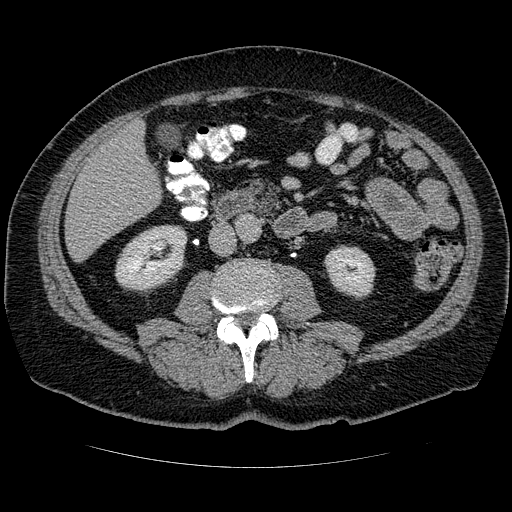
Picture 1: Delayed-phase CT, axial slice, soft-tissue window.
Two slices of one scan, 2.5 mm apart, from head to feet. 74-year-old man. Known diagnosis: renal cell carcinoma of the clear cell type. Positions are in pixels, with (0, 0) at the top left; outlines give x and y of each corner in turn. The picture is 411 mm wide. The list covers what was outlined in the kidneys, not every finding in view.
Right kidney: 6.8 cm in long axis; <outline>165 224 180 226 185 230 187 240 183 263 173 277 147 291 129 290 119 284 115 276 116 263 121 249 135 235 153 226</outline>. The left kidney is seen (4.8 × 3.8 cm); <outline>343 245 357 247 368 254 375 268 373 289 369 295 358 299 335 290 328 277 323 263 325 256 331 249</outline>.
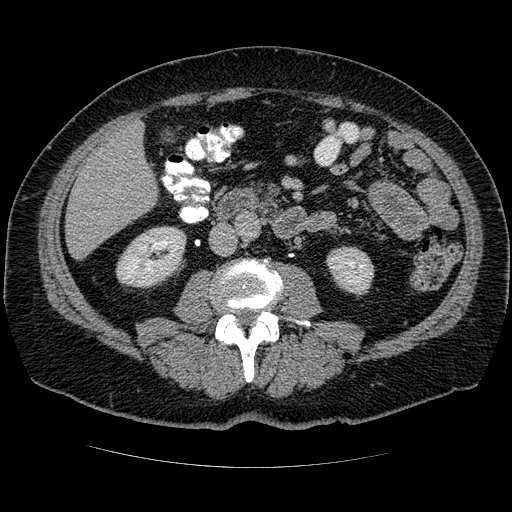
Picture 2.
The right kidney is seen (6.6 × 4.3 cm); <outline>157 226 173 226 184 231 186 242 182 263 173 276 148 288 121 285 116 277 116 264 123 250 136 235</outline>. Left kidney: 4.5 × 3.5 cm; <outline>342 246 354 247 362 250 369 256 374 266 374 275 371 286 366 293 359 296 343 291 335 286 325 262 331 249</outline>.